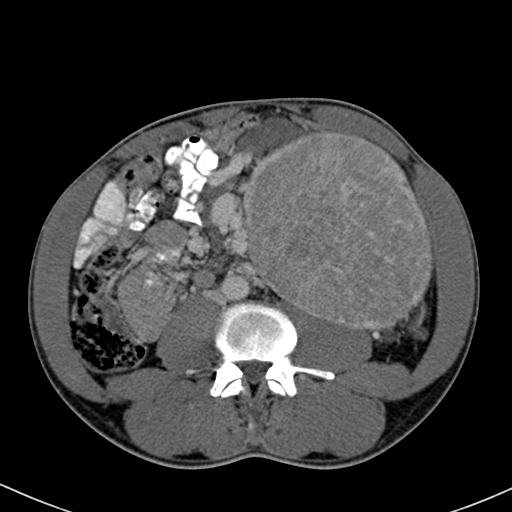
Picture 1: Contrast-enhanced CT, axial slice, soft-tissue window (W 450, L 110).
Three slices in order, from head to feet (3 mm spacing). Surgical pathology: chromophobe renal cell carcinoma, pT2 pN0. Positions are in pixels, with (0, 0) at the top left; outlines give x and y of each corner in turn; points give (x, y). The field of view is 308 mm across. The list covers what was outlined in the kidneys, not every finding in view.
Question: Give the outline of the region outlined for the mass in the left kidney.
Answer: <outline>338 132 362 137 377 144 398 163 423 214 432 255 432 272 422 299 408 316 393 326 383 328 351 328 343 324 330 323 310 316 284 301 259 276 248 254 244 193 255 168 275 149 308 133</outline>.
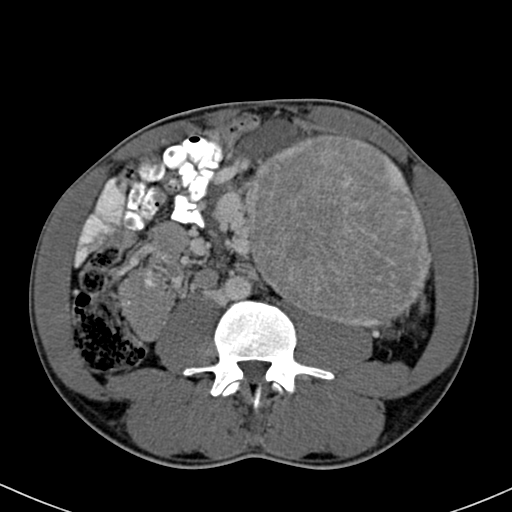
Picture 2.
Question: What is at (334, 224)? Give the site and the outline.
Answer: Region outlined for the mass in the left kidney; <outline>327 135 367 142 390 158 398 169 400 180 408 188 422 218 430 255 428 275 422 292 407 311 393 321 379 326 351 326 314 316 295 307 265 282 252 257 245 195 250 181 267 158 305 138</outline>.
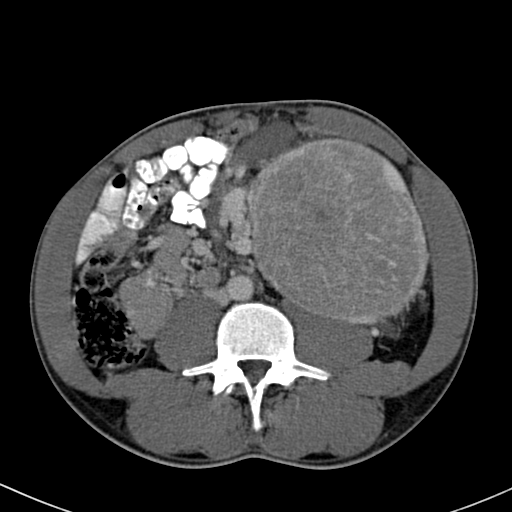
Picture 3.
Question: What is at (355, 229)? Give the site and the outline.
Answer: Region outlined for the mass in the left kidney; <outline>339 138 367 146 392 164 397 182 408 192 418 213 428 255 423 282 412 301 395 316 371 323 351 323 319 316 284 298 263 277 253 252 248 195 250 184 273 158 305 142</outline>.